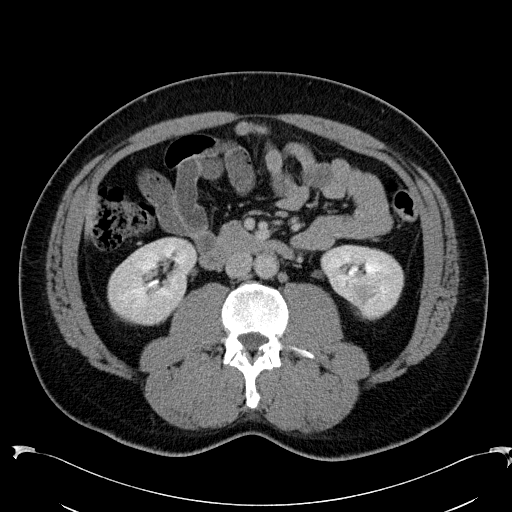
Picture 1: Contrast-enhanced CT, axial slice, soft-tissue window (W 350, L 50).
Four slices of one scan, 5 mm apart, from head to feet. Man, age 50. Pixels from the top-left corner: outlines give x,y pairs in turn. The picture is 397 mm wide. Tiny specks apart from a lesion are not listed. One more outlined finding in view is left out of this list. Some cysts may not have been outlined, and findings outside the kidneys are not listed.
| Finding | Details | Position |
|---|---|---|
| Right kidney | 8.1 cm in long axis | outline (165,237,177,237,192,243,196,260,187,278,185,294,178,306,162,322,153,325,133,324,121,319,110,309,107,298,108,280,114,268,131,253,143,245) |
| Left kidney | 7.0 × 5.2 cm | outline (341,245,356,245,391,254,403,274,403,285,395,307,373,320,362,318,333,290,320,263,322,253) |
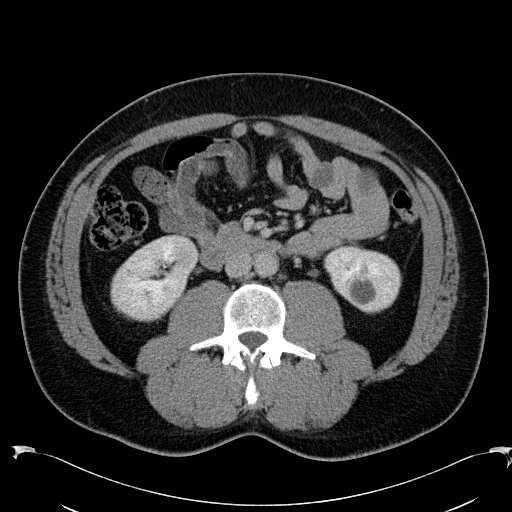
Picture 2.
| Finding | Details | Position |
|---|---|---|
| Right kidney | 8.0 cm in long axis | outline (167,235,179,235,191,239,197,251,197,260,184,291,170,310,158,319,140,321,114,309,110,299,110,283,117,268,133,252) |
| Left kidney | 6.5 cm in long axis | outline (342,246,352,246,388,255,398,265,400,275,398,294,393,304,374,312,355,307,335,289,324,267,325,254) |
| Left renal cyst | 2.3 cm in long axis | outline (355,279,367,279,371,281,375,291,373,300,366,304,359,304,352,301,349,292,349,286,351,281) |
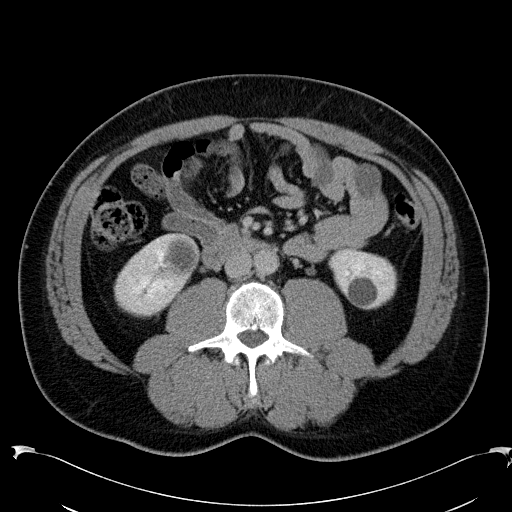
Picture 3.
| Finding | Details | Position |
|---|---|---|
| Right kidney | – | outline (180,233,192,238,198,251,197,262,192,246,179,239,168,244,162,256,163,263,174,274,192,272,183,288,168,307,158,314,147,317,135,316,118,308,114,299,113,285,118,273,133,253,164,234) |
| Cyst in the lower pole of the right kidney | 2.8 × 2.6 cm | outline (179,240,192,246,196,255,196,263,193,270,190,272,180,274,174,273,163,261,163,256,168,244,173,241) |
| Left renal cyst | 2.5 × 2.4 cm | outline (356,277,369,278,376,287,376,298,367,306,358,307,348,299,348,284) |
| Left kidney | – | outline (347,248,386,257,397,273,394,296,377,308,360,308,370,305,376,299,376,287,369,277,356,276,348,284,346,298,340,291,328,265,330,254) |
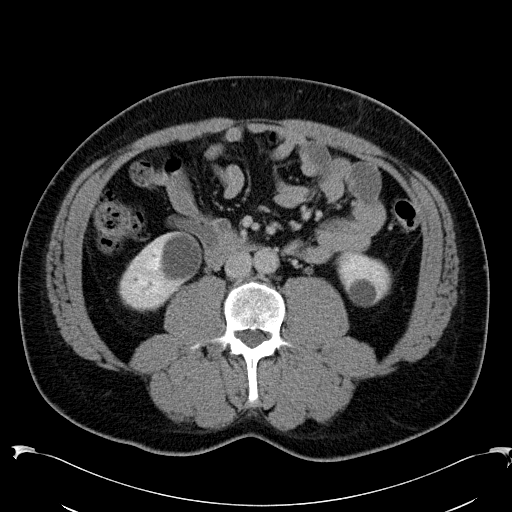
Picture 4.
| Finding | Details | Position |
|---|---|---|
| Right kidney | – | outline (167,232,186,233,172,236,164,242,159,268,165,280,189,280,156,310,139,311,126,306,118,293,118,285,133,257) |
| Cyst in the lower pole of the right kidney | 3.9 × 3.2 cm | outline (187,234,195,239,200,249,201,258,198,268,190,278,165,279,160,268,163,245,172,236) |
| Left renal cyst | 2.4 cm in long axis | outline (358,279,365,279,373,283,376,291,376,295,372,305,368,306,358,305,350,299,347,291,352,281) |
| Left kidney | – | outline (340,253,362,253,381,260,391,275,388,294,373,304,377,291,373,283,365,278,351,281,345,291,336,264) |